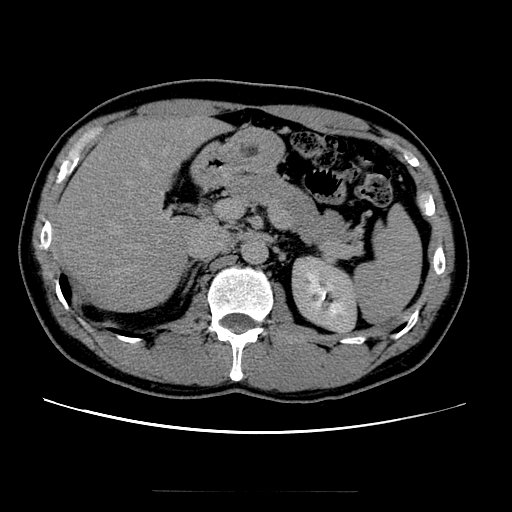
Picture 1: Axial slice of a contrast-enhanced CT (delayed phase), soft-tissue window (W 300, L 70).
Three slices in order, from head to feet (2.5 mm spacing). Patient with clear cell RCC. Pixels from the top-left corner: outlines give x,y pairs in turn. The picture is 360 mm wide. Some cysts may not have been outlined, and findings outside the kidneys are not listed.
The picture shows the left kidney, 6.4 cm in long axis, mean 110 HU; outline (303,256,318,257,348,274,356,305,356,318,352,330,344,333,327,330,300,314,291,287,292,267,295,259).
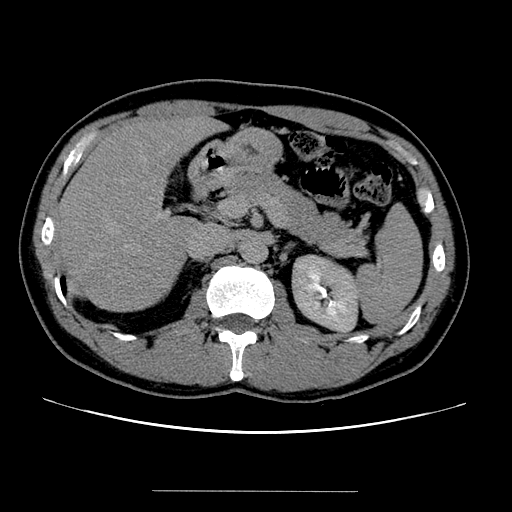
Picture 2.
The picture shows the left kidney, 6.5 × 4.5 cm, averaging 110 HU; outline (314,254,329,258,351,271,357,290,357,318,353,330,340,332,328,329,306,318,296,306,291,287,292,268,296,258).
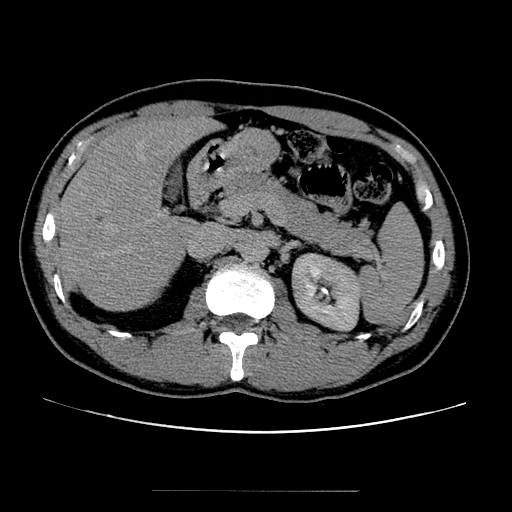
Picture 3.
The left kidney is seen (6.4 cm in long axis, about 100 HU); outline (308,253,319,254,345,264,355,273,359,286,358,315,352,330,333,330,305,316,296,305,291,285,295,258).